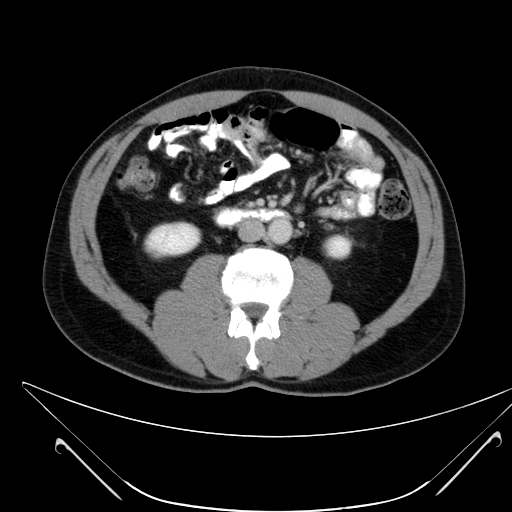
Picture 1: Axial slice of a venous-phase CT, soft-tissue window (W 350, L 50).
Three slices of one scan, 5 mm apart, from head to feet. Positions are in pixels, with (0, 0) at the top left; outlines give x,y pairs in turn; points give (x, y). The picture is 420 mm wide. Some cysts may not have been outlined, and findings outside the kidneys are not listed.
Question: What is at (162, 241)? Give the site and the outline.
Answer: Right kidney, 49 × 30 mm; outline (184,221,194,224,200,231,201,238,197,247,181,255,155,259,144,250,145,236,158,224).
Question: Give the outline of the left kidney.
Answer: Outline (335,234,345,234,354,240,355,242,351,247,350,253,346,258,341,260,332,259,326,257,322,250,323,242,326,237), 28 mm in long axis.
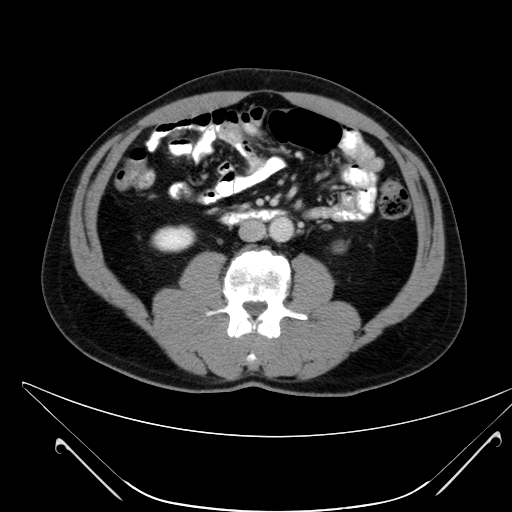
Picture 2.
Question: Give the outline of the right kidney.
Answer: Outline (186,225,196,233,196,240,193,245,177,252,157,250,150,243,155,230,166,226), 39 × 22 mm.
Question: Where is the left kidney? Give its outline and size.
Answer: Outline (338,240,343,240,346,242,346,250,341,253,336,253,332,250,332,244), 14 mm in long axis.
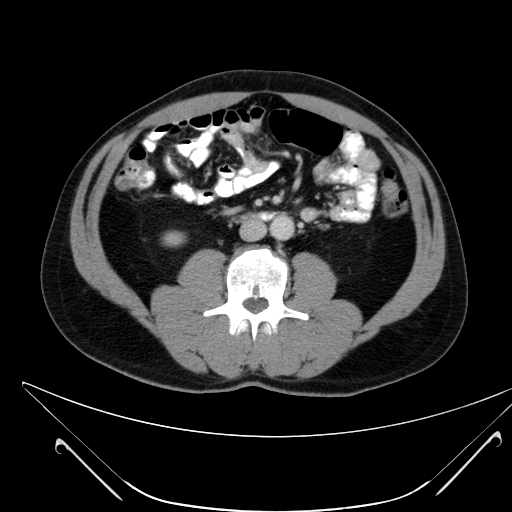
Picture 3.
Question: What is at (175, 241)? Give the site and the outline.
Answer: Right kidney, 21 × 15 mm; outline (168,230,176,230,184,232,186,236,186,242,176,247,171,247,164,245,161,239,163,233).